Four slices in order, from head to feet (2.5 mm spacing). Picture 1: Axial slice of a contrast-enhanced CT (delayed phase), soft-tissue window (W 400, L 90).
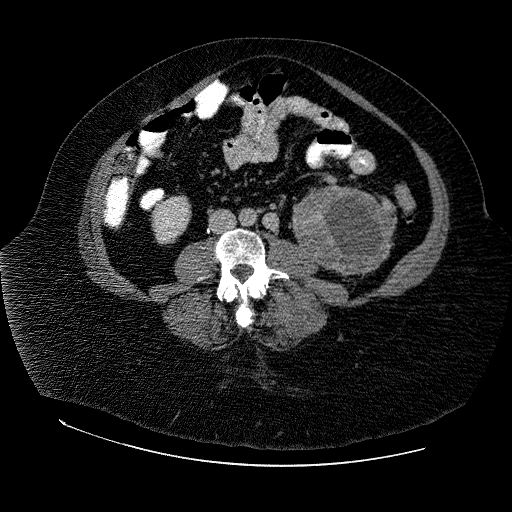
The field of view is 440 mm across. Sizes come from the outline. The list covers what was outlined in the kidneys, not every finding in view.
- Right kidney: 48 × 33 mm, mean 145 HU
- Tumor in the left kidney: 93 × 74 mm, about 55 HU
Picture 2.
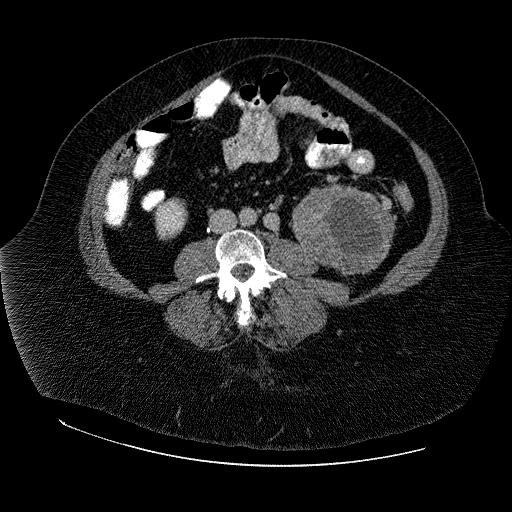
- Right kidney: 40 × 29 mm
- Tumor in the left kidney: 91 mm in long axis, mean 55 HU
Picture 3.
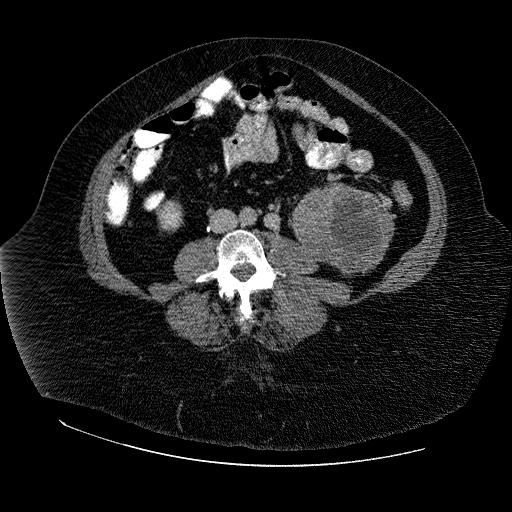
- Right kidney: 23 mm in long axis, averaging 130 HU
- Tumor in the left kidney: 90 × 74 mm, mean 55 HU
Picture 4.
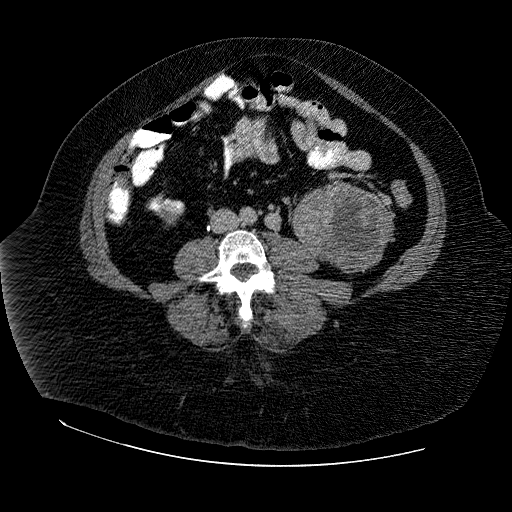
- Right kidney: 9 × 6 mm
- Tumor in the left kidney: 89 × 73 mm, about 60 HU
Pathology of the tumor in the left kidney: clear cell RCC.